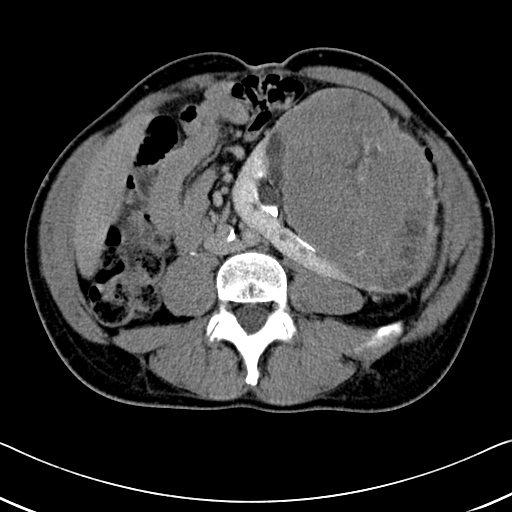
Picture 1: Contrast-enhanced CT (delayed phase), axial slice, soft-tissue window (W 300, L 70).
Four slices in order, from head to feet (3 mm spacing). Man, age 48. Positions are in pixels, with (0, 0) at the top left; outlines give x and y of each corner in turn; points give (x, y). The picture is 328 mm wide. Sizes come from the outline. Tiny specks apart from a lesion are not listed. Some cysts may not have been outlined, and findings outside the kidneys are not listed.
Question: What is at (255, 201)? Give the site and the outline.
Answer: Left kidney; <outline>264 137 267 137 265 155 267 175 278 190 279 204 283 214 283 225 308 245 317 259 334 269 338 278 312 271 283 255 269 241 247 227 236 212 232 195 235 180 249 154</outline>.
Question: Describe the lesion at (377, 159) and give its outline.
Answer: Mass in the left kidney, 14.1 × 10.0 cm, mean 55 HU; <outline>348 88 375 98 400 128 410 132 424 149 433 174 433 193 437 203 437 255 431 272 405 292 371 292 339 278 334 269 317 259 284 218 279 190 268 175 266 135 283 112 318 90</outline>.
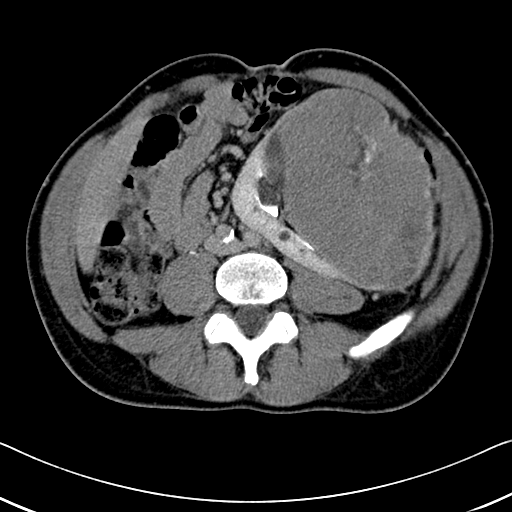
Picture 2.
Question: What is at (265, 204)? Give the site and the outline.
Answer: Left kidney; <outline>264 136 266 137 263 147 265 175 279 194 279 205 285 216 284 224 306 243 317 259 326 264 336 276 317 272 284 255 271 243 242 224 235 213 232 202 235 180 250 152</outline>.
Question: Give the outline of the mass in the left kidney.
Answer: <outline>346 88 369 95 383 105 388 113 391 125 412 137 423 150 431 176 430 191 434 206 433 224 436 233 429 265 420 278 402 290 395 292 369 290 339 278 326 264 317 259 306 243 298 237 284 215 279 194 267 179 264 163 266 131 272 128 282 113 317 91</outline>, 13.9 × 9.8 cm, averaging 55 HU.
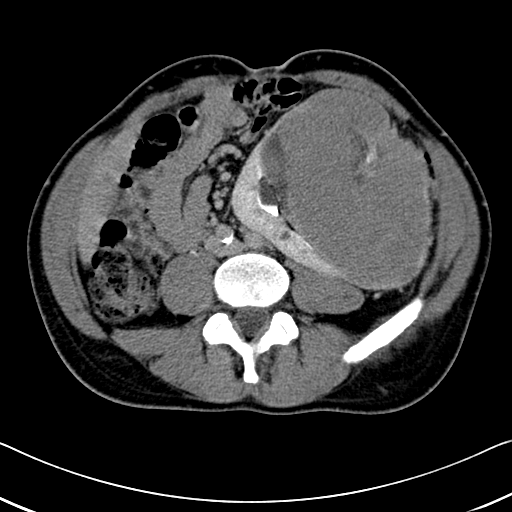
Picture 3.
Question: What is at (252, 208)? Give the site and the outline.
Answer: Left kidney, mean 125 HU; <outline>262 139 260 163 263 179 280 200 288 226 334 274 317 271 289 258 271 243 249 230 236 217 231 202 235 181 250 152</outline>.
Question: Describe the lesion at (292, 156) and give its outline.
Answer: Mass in the left kidney, 13.7 × 9.7 cm, mean 60 HU; <outline>329 88 347 88 374 98 388 113 390 128 399 136 411 140 423 153 429 177 427 193 431 203 432 242 425 266 416 279 403 287 369 289 335 275 294 231 279 197 264 179 261 152 264 135 283 112 315 92</outline>.
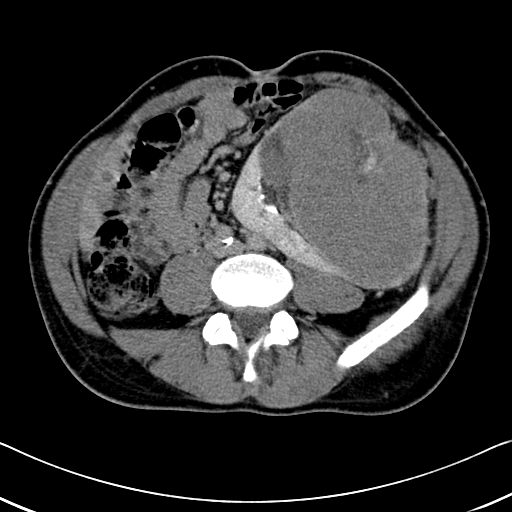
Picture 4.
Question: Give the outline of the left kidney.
Answer: <outline>259 144 258 159 264 185 285 207 291 226 331 273 305 266 289 258 260 235 248 231 235 217 231 205 234 186 243 164 255 145</outline>, mean 125 HU.
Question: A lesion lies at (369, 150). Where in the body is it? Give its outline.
Answer: Mass in the left kidney, 13.6 × 9.5 cm, about 60 HU; <outline>344 85 374 98 388 113 389 129 393 135 410 144 422 156 427 178 430 242 418 273 397 287 365 288 331 273 291 226 285 207 264 185 259 152 264 132 296 104 322 89</outline>.
The mass in the left kidney proved to be papillary renal cell carcinoma.